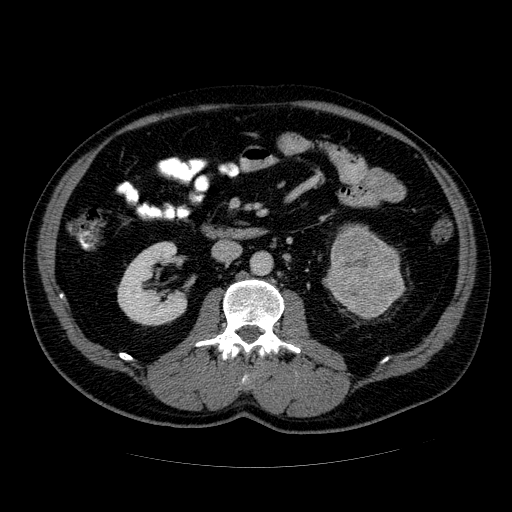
Picture 1: Axial slice of a contrast-enhanced CT (venous phase), soft-tissue window (W 400, L 90).
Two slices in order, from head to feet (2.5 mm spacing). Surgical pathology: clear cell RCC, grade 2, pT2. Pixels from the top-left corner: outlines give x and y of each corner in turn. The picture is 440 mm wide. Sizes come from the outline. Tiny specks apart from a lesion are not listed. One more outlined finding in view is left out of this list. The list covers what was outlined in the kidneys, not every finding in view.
The right kidney is seen (76 × 62 mm, about 155 HU); <outline>171 242 176 248 177 263 155 264 153 274 144 287 162 293 177 290 184 292 187 300 186 309 168 323 141 325 130 319 120 308 117 288 127 266 141 251 153 244</outline>. The left kidney (part 1 of 3) is seen (13 × 2 mm); <outline>332 246 332 254 331 261 330 259 330 255</outline>. The left kidney (part 2 of 3) is seen; <outline>333 296 357 315 347 310 345 306 341 305</outline>. The left kidney (part 3 of 3) is seen; <outline>401 296 387 311 375 317 384 311 391 302</outline>. Tumor in the left kidney: 85 mm in long axis, averaging 105 HU; <outline>347 223 366 225 379 240 399 252 399 270 405 290 373 318 360 317 322 283 332 261 335 237 340 227</outline>.
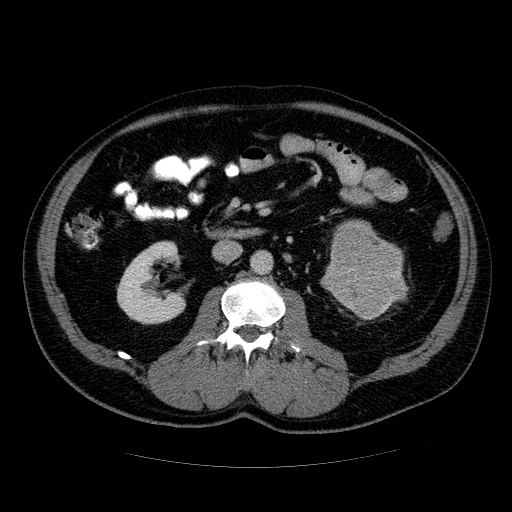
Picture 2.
The picture shows the right kidney, 76 mm in long axis, mean 150 HU; <outline>169 241 176 246 179 263 176 269 173 263 159 262 153 265 153 277 157 282 153 290 158 295 164 290 180 292 185 306 174 318 157 324 142 324 128 318 121 309 116 298 117 286 127 265 141 251 157 242</outline>. The picture shows a tumor in the left kidney, 89 × 77 mm, averaging 105 HU; <outline>359 218 369 222 378 236 396 244 403 251 402 273 408 286 407 300 389 305 375 318 359 318 319 283 331 259 333 229 345 219</outline>.